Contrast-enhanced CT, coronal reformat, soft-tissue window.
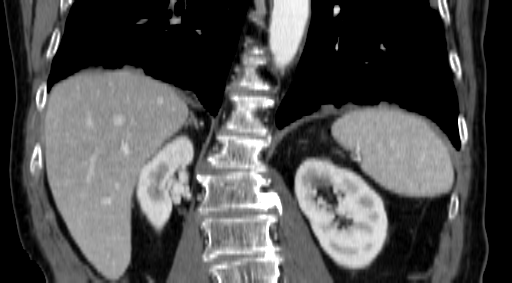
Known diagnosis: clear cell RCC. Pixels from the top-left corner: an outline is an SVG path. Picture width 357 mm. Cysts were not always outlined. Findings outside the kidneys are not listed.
Right kidney: outline M177 136H185L193 144V160L176 173L172 188V210L165 224L155 228L140 210L135 195L139 176L144 166L161 147Z. The picture shows the left kidney, 87 × 53 mm; outline M306 158H320L350 169L379 194L383 201L387 220L384 243L377 257L366 267L346 268L329 257L320 245L309 219L300 207L295 191L296 173Z.